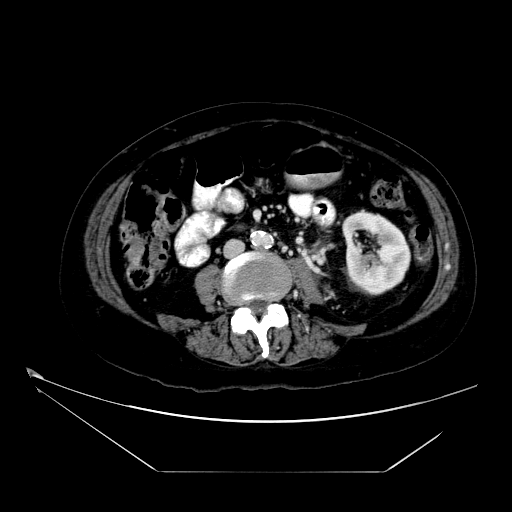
Contrast-enhanced CT, axial slice, soft-tissue window (W 300, L 70).
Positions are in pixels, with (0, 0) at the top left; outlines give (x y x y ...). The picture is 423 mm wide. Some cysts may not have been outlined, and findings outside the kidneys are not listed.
- Left kidney: 71 mm in long axis; outline (364 211 384 216 402 232 408 244 410 260 403 279 392 289 377 295 360 290 350 280 348 273 346 247 342 224 350 214)